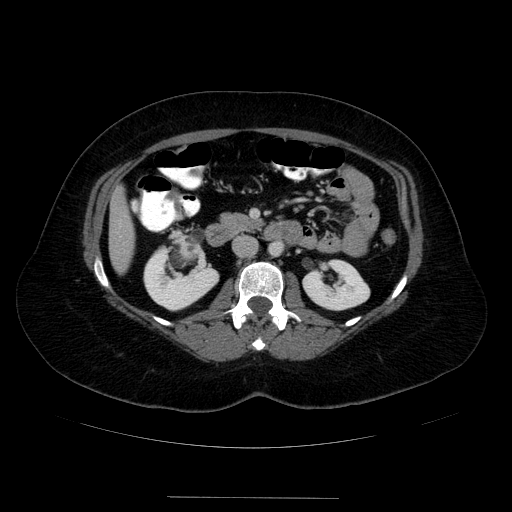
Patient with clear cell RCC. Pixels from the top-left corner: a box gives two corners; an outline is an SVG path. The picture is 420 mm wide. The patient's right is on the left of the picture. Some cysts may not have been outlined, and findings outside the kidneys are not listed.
Outer part of the region outlined for the mass in the lower pole of the right kidney (part 1 of 2): box x1=176 y1=243 x2=181 y2=250. Outer part of the region outlined for the mass in the lower pole of the right kidney (part 2 of 2): outline M186 237H192L197 241L198 249L197 255H183L184 240Z. The picture shows the right kidney, 62 × 59 mm; outline M183 240V255H197L199 246L207 262L217 271L218 281L193 304L172 311L156 304L147 294L143 274L145 263L157 247L164 245L170 254L180 249V244L177 241Z. The left kidney is seen (57 × 42 mm); outline M336 259L347 262L357 269L367 283L369 295L368 300L361 304L343 310H332L315 304L305 293L302 281L305 274Z.
Axial slice of a contrast-enhanced CT, soft-tissue window.